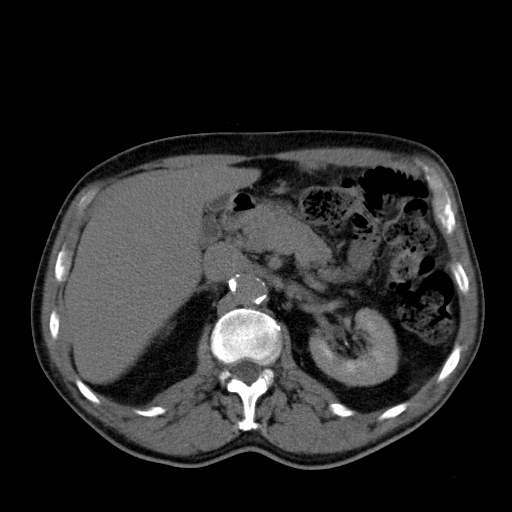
Contrast-enhanced CT (delayed phase), axial slice, soft-tissue window (W 400, L 90).
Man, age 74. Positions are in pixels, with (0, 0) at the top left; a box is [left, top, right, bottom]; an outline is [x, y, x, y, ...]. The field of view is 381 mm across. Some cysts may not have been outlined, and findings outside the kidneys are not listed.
| Finding | Details | Position |
|---|---|---|
| Right kidney | – | box [165, 327, 171, 334] |
| Left kidney | 70 × 60 mm | outline [362, 307, 373, 308, 387, 319, 393, 330, 399, 352, 397, 369, 389, 378, 379, 383, 349, 386, 330, 377, 315, 365, 308, 348, 312, 330, 326, 320, 332, 325, 338, 324, 337, 314, 353, 315] |